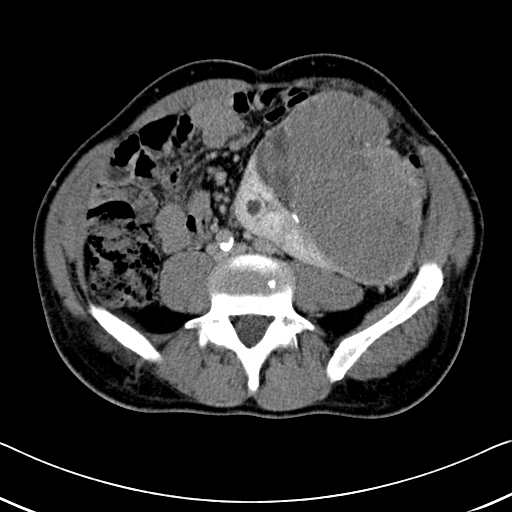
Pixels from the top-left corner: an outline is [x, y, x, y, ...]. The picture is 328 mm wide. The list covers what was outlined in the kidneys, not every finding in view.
| Finding | Details | Position |
|---|---|---|
| Left kidney | – | outline [253, 153, 261, 183, 295, 215, 302, 239, 327, 268, 293, 258, 271, 242, 254, 237, 236, 218, 233, 204, 236, 191] |
| Mass in the left kidney | 13.2 × 9.0 cm | outline [329, 89, 347, 91, 375, 104, 388, 123, 386, 145, 396, 150, 423, 185, 422, 224, 417, 252, 409, 272, 403, 278, 370, 286, 332, 271, 302, 239, 295, 215, 261, 182, 256, 171, 254, 153, 264, 133, 281, 121, 295, 104, 317, 92] |
Tissue diagnosis of the mass in the left kidney: papillary RCC.
Delayed-phase CT, axial slice, soft-tissue window.